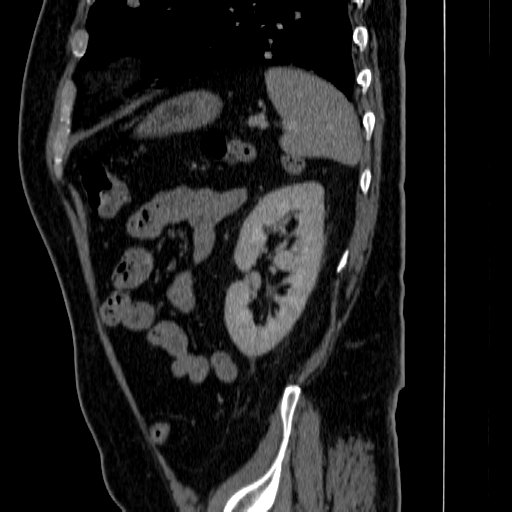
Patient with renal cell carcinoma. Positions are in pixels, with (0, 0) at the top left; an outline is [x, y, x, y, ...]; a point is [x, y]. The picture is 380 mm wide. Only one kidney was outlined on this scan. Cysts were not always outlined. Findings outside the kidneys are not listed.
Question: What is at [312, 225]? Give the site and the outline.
Answer: Left kidney, about 110 HU; outline [316, 181, 323, 189, 325, 238, 315, 284, 301, 315, 284, 339, 263, 355, 248, 357, 230, 339, 224, 319, 227, 288, 235, 280, 244, 277, 233, 257, 238, 234, 261, 197, 273, 189, 293, 183].
Contrast-enhanced CT (venous phase), sagittal reformat, soft-tissue window (W 450, L 110).